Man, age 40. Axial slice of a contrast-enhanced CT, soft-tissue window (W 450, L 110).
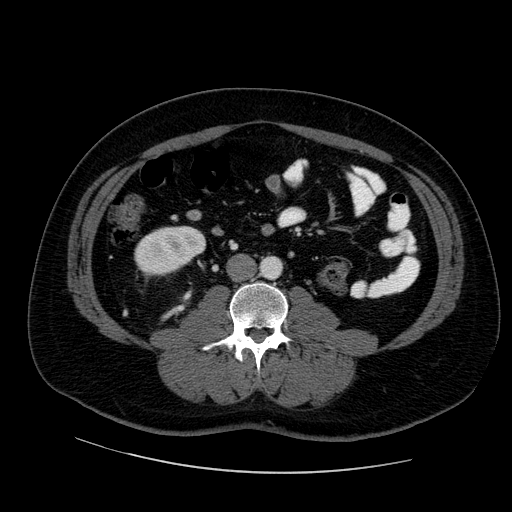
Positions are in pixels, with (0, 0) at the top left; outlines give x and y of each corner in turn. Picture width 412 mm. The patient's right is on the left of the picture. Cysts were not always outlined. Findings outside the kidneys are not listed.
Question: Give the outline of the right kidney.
Answer: <outline>188 226 197 228 203 234 206 243 203 253 171 273 161 276 144 274 135 264 133 253 136 244 144 235 158 227</outline>, 6.1 cm in long axis, about 185 HU.